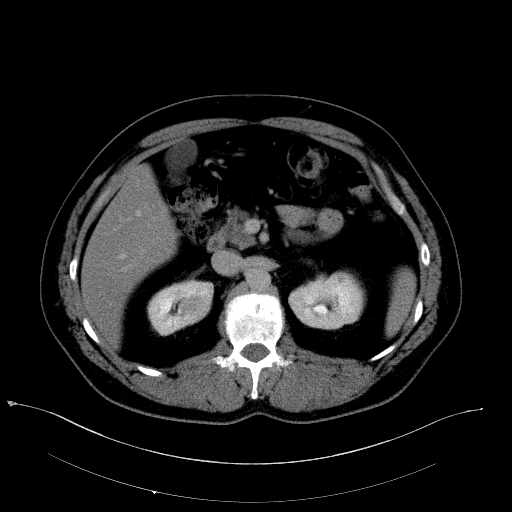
Picture 1: Axial slice of a contrast-enhanced CT, soft-tissue window.
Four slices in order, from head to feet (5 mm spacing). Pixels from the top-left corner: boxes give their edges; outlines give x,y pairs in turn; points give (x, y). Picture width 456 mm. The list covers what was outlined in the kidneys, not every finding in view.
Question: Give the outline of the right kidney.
Answer: Outline (187,279,211,281,213,295,205,317,164,336,152,330,147,317,147,303,154,293,164,286), 69 × 43 mm.
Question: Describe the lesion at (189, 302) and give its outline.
Answer: Edge of the tumor in the upper pole of the right kidney, 24 × 18 mm; outline (190,296,199,296,204,299,208,306,205,315,198,316,185,313,182,308,182,303,185,298).
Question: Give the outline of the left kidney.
Answer: Outline (339,270,349,270,355,273,365,289,366,298,358,320,336,329,307,326,292,312,288,296,306,280,319,273,329,275), 70 mm in long axis.
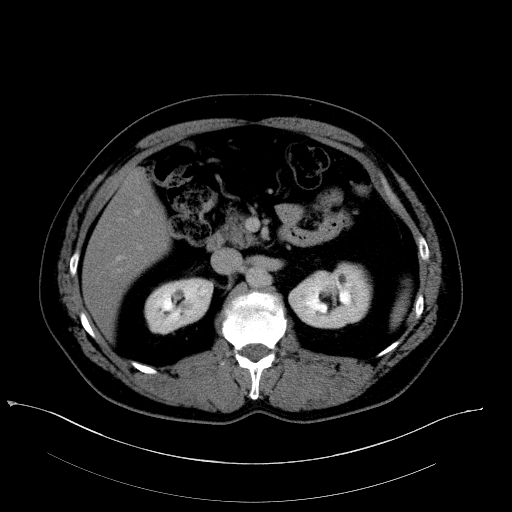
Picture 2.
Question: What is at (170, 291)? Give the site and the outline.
Answer: Right kidney, 71 × 45 mm; outline (193,276,213,281,210,304,203,317,172,333,152,333,147,326,144,306,155,287,171,280).
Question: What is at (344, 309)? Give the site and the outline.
Answer: Left kidney, 76 × 56 mm; outline (344,261,360,264,366,270,372,287,370,305,365,317,357,322,348,323,337,328,314,327,302,322,291,308,288,300,290,290,318,270,331,272,337,264).
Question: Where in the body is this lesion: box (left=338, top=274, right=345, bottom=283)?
Answer: Cyst in the upper pole of the left kidney, 9 × 7 mm.
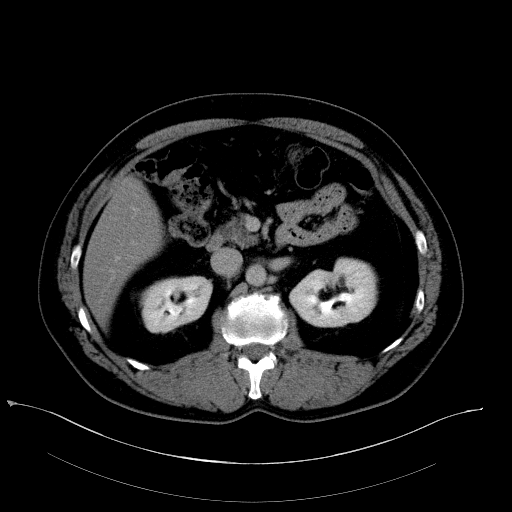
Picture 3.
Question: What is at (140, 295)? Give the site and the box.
Answer: Outer part of the right renal cyst, 6 × 4 mm; box (left=137, top=293, right=141, bottom=299).
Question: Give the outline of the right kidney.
Answer: Outline (199,275,211,281,210,299,200,318,166,333,152,333,144,326,139,301,147,286,173,276), 72 mm in long axis.
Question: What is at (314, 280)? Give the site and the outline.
Answer: Left kidney, 82 mm in long axis; outline (340,257,360,259,370,264,378,280,377,300,370,314,358,322,349,322,341,327,317,327,302,319,291,305,289,295,291,289,312,270,331,271,336,259).
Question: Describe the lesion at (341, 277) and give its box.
Answer: Cyst in the upper pole of the left kidney, 9 mm in long axis; box (left=339, top=275, right=344, bottom=284).
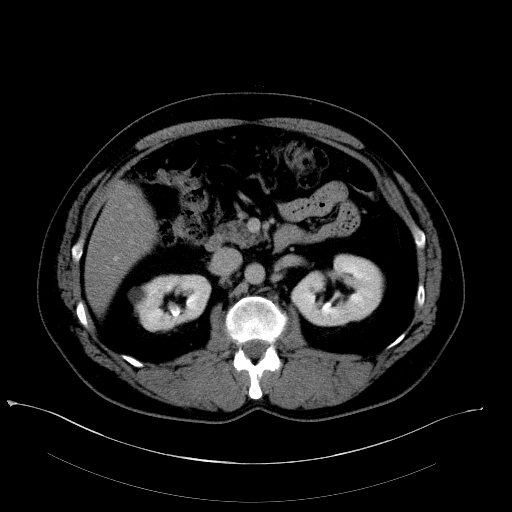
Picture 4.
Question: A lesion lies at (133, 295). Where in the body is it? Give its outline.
Answer: Right renal cyst, 18 × 17 mm; outline (140,286,146,291,146,299,138,304,133,304,130,300,128,293,132,287).
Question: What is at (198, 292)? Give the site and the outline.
Answer: Right kidney, 73 × 49 mm; outline (196,274,210,281,210,295,199,317,163,332,148,331,139,322,133,305,146,300,147,291,141,286,155,276).
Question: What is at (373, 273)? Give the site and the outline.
Answer: Left kidney, 86 mm in long axis; outline (337,254,353,254,375,263,384,278,381,301,370,315,358,321,335,326,319,326,307,321,291,301,291,291,299,280,312,270,332,269,334,256).